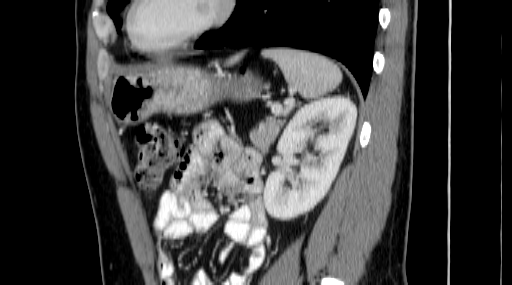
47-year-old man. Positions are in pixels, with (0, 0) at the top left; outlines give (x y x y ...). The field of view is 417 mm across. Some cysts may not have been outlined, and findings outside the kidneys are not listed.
FINDINGS: The left kidney is seen (116 × 56 mm); outline (342 95 349 98 356 108 354 130 330 188 306 213 289 220 278 220 270 216 264 204 263 191 270 172 286 164 276 148 289 120 303 105 318 98).
Contrast-enhanced CT, sagittal reformat, soft-tissue window.